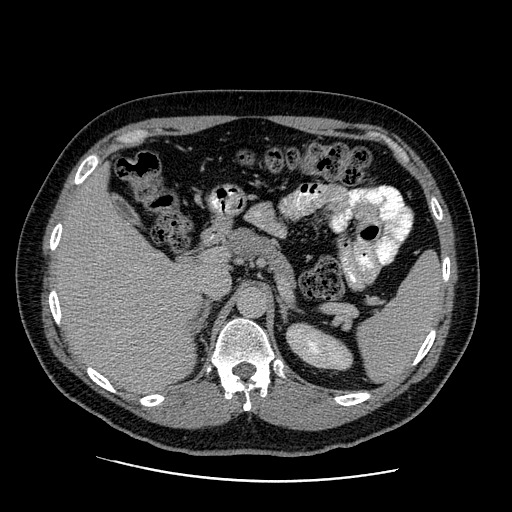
Axial slice of a contrast-enhanced CT (delayed phase), soft-tissue window.
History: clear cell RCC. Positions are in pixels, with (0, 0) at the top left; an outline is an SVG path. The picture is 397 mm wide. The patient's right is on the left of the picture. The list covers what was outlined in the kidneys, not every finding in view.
[{"finding": "left kidney", "details": "5.7 × 2.8 cm", "outline": "M296 323H305L340 340L352 355L350 367L345 369H326L306 363L289 346L285 336L288 327Z"}]